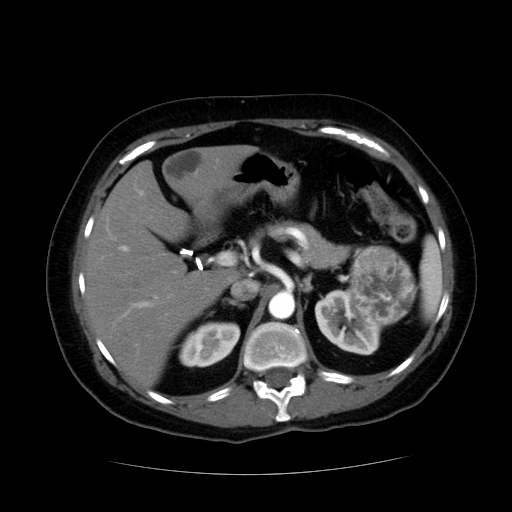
Picture 1: Axial slice of a contrast-enhanced CT, soft-tissue window (W 450, L 110).
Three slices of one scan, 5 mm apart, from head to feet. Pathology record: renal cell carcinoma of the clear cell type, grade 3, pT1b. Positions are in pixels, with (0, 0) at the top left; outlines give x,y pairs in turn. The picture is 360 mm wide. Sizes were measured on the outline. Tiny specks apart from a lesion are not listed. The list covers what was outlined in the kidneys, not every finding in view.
The right kidney is seen (4.9 × 2.9 cm, mean 180 HU); outline (211,321,233,322,239,325,240,335,236,345,220,361,204,367,190,367,179,362,178,354,182,341,197,326). The picture shows the left kidney, outline (348,287,349,302,357,317,371,326,383,328,377,350,367,355,344,351,321,334,315,317,315,306,326,293). Tumor in the left kidney: 5.9 × 4.8 cm, about 110 HU; outline (370,245,384,245,395,250,409,264,416,286,415,298,409,311,396,322,383,327,371,326,360,319,350,301,348,288,354,255,359,248).
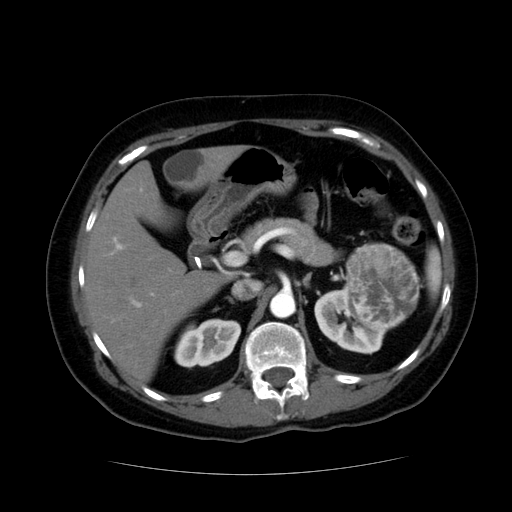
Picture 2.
The right kidney is seen (5.3 cm in long axis); outline (214,318,239,323,241,331,235,346,221,361,207,366,181,366,175,362,175,344,188,324,197,324). Left kidney: outline (343,279,346,279,348,303,357,320,373,331,387,331,377,351,368,354,343,349,319,329,314,313,315,303,321,294,340,288). A tumor in the left kidney is seen (6.4 × 5.3 cm, about 105 HU); outline (369,242,381,242,398,248,413,262,420,279,419,296,412,314,385,331,373,330,357,320,346,289,347,259,355,247).
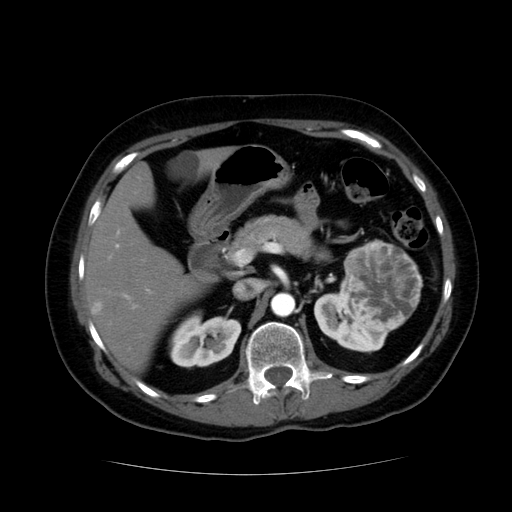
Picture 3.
The picture shows the right kidney, 5.5 × 3.9 cm; outline (194,312,199,312,203,321,220,316,235,319,240,323,241,330,233,350,220,361,206,366,184,367,172,361,170,338,178,323). The picture shows the left kidney, outline (343,277,342,287,355,321,367,331,389,332,379,350,361,352,344,348,320,330,314,315,315,302,322,294,338,290). A tumor in the left kidney is seen (6.6 × 5.6 cm, averaging 100 HU); outline (375,239,402,248,415,261,422,280,419,301,412,315,396,329,388,332,367,330,355,321,343,286,343,261,353,248).